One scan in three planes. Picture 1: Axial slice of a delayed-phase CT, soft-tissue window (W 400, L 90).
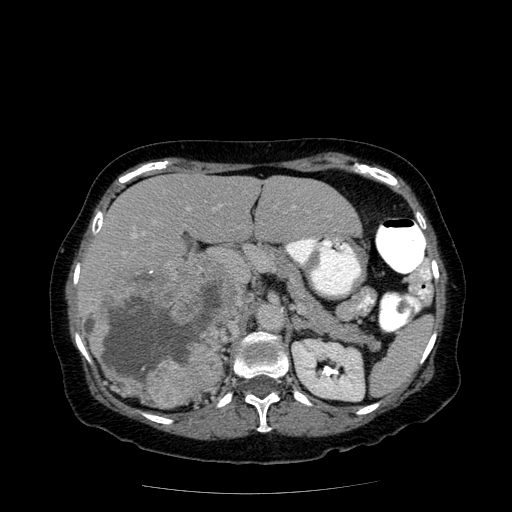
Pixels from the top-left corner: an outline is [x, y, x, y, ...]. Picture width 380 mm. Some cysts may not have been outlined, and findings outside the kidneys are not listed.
Mass in the right kidney: 122 × 105 mm, averaging 80 HU; outline [201, 252, 222, 263, 241, 287, 243, 302, 235, 332, 219, 350, 223, 365, 223, 374, 220, 381, 210, 390, 172, 408, 161, 408, 155, 406, 142, 391, 118, 381, 103, 369, 90, 348, 87, 318, 94, 308, 103, 289, 112, 280, 118, 277, 137, 276, 167, 261, 179, 263, 190, 255]. Left kidney: 66 mm in long axis, mean 190 HU; outline [316, 339, 357, 349, 363, 363, 365, 390, 362, 399, 357, 401, 330, 399, 311, 393, 296, 374, 291, 352, 292, 343].
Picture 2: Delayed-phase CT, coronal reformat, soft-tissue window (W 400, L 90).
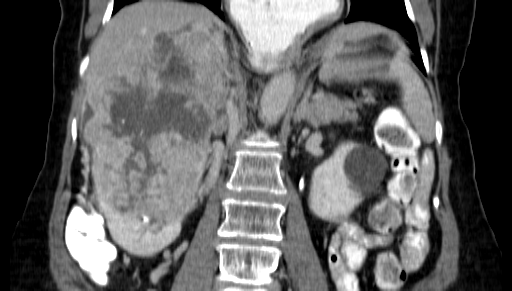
The right kidney is seen (mean 170 HU); outline [100, 202, 107, 202, 115, 208, 126, 212, 157, 218, 164, 222, 171, 222, 182, 218, 183, 219, 180, 231, 174, 241, 153, 256, 136, 256, 130, 254, 114, 242, 109, 231, 106, 220, 99, 209]. A mass in the right kidney is seen (160 × 100 mm, about 95 HU); outline [195, 22, 213, 24, 223, 32, 228, 46, 232, 86, 241, 93, 237, 114, 227, 130, 210, 139, 210, 153, 195, 207, 185, 217, 165, 221, 126, 211, 107, 201, 100, 202, 98, 205, 92, 179, 92, 152, 83, 137, 85, 117, 92, 110, 92, 95, 102, 87, 142, 72, 150, 40, 156, 32, 174, 34, 187, 30]. The left kidney is seen (averaging 180 HU); outline [348, 141, 358, 143, 348, 151, 342, 166, 349, 189, 362, 199, 350, 215, 338, 221, 321, 219, 313, 213, 308, 203, 312, 172, 341, 143]. A cyst in the left kidney is seen (40 × 33 mm, averaging 20 HU); outline [355, 146, 367, 146, 378, 150, 386, 162, 383, 177, 376, 191, 369, 197, 360, 197, 349, 189, 344, 173, 345, 158].
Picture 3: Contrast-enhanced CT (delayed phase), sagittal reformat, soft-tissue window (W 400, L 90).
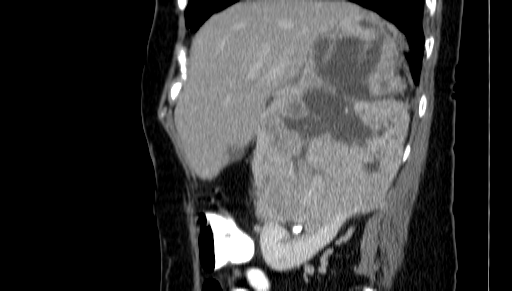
Right kidney: mean 175 HU; outline [354, 213, 326, 246, 296, 268, 275, 270, 264, 260, 260, 236, 264, 223, 268, 220, 288, 224, 322, 224, 339, 214]. The picture shows a mass in the right kidney, 164 × 110 mm, about 95 HU; outline [345, 20, 370, 22, 381, 32, 385, 53, 393, 57, 396, 72, 403, 84, 395, 97, 406, 105, 409, 118, 402, 163, 380, 205, 372, 211, 339, 213, 322, 223, 288, 223, 272, 219, 266, 206, 257, 197, 252, 166, 261, 114, 272, 98, 274, 91, 300, 75, 312, 44, 320, 34, 335, 29].
In three dimensions the mass in the right kidney is 122 × 105 × 158 mm (long axis, short axis, height), with a volume near 940 mL.
The mass in the right kidney proved to be renal cell carcinoma of the clear cell type.